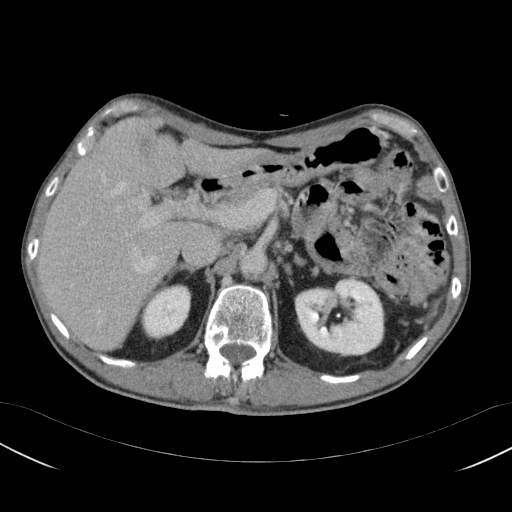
Picture 1: Axial slice of a contrast-enhanced CT, soft-tissue window (W 400, L 50).
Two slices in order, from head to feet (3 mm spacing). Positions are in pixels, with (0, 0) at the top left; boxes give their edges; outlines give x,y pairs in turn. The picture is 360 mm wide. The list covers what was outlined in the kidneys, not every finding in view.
| Finding | Details | Position |
|---|---|---|
| Right kidney | 45 × 30 mm, about 155 HU | outline (173,285,187,286,190,292,190,306,188,316,179,329,161,338,153,338,147,336,142,329,140,320,143,308,151,295,163,287) |
| Left kidney (part 1 of 2) | 5 mm in long axis | box (left=336, top=312, right=340, bottom=318) |
| Left kidney (part 2 of 2) | 69 mm in long axis | outline (345,278,361,280,377,293,382,305,384,332,381,342,368,352,356,355,341,355,315,346,302,332,296,317,295,295,312,288,332,287,338,280) |
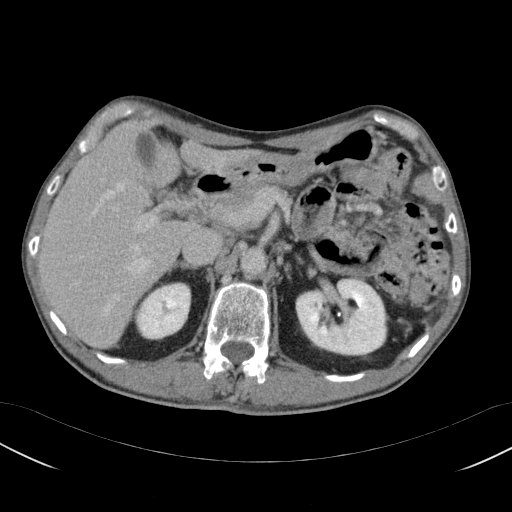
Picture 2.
| Finding | Details | Position |
|---|---|---|
| Right kidney | 48 × 34 mm, mean 160 HU | outline (187,284,191,301,187,319,180,330,160,339,142,337,136,329,134,318,145,295,162,285) |
| Left kidney | 70 mm in long axis | outline (342,278,363,280,379,293,384,306,387,330,383,345,362,355,343,355,315,346,301,329,295,310,296,298,305,291,329,285,335,286,338,279) |